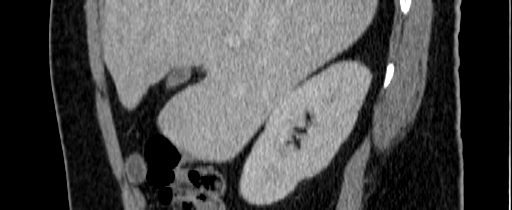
Contrast-enhanced CT, sagittal reformat, soft-tissue window (W 350, L 50).
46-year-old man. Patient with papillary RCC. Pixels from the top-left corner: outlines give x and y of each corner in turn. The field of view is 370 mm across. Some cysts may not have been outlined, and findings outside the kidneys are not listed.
- Right kidney: mean 100 HU; <outline>338 61 359 61 369 70 371 81 351 131 328 164 313 176 302 180 291 192 277 201 261 206 249 203 240 191 245 161 279 100</outline>